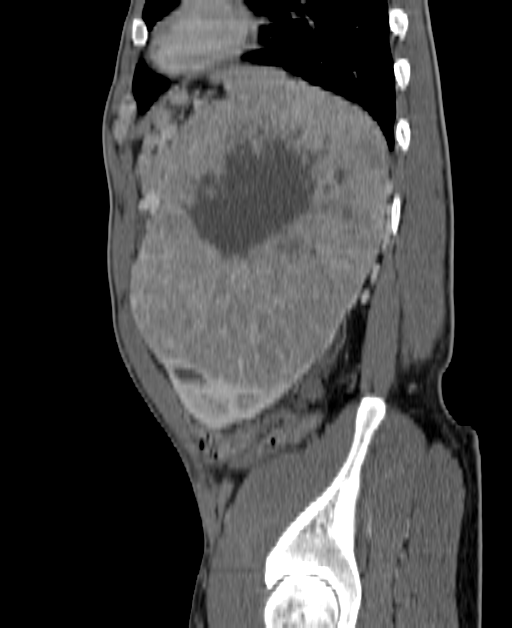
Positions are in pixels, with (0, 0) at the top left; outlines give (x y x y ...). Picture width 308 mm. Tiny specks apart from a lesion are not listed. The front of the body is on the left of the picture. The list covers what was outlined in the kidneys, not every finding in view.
FINDINGS:
1. The left kidney is seen; outline (199 374 206 379 218 379 224 383 236 384 244 389 269 389 278 384 286 384 289 386 277 402 255 417 246 418 227 428 209 428 197 422 184 406 174 387 172 376 189 379).
2. The region outlined for the mass in the left kidney is seen; outline (291 80 302 80 306 84 316 85 320 88 327 90 351 103 359 106 378 126 390 156 388 172 390 192 384 215 385 236 375 262 352 307 339 324 337 332 331 343 307 372 294 383 278 383 269 388 244 388 236 383 224 383 218 378 206 378 200 373 195 373 189 378 176 377 170 370 158 362 155 354 144 341 136 323 132 290 133 284 138 280 150 289 149 297 159 304 165 302 173 297 176 285 185 282 189 271 186 261 193 257 196 252 195 245 189 237 191 231 182 221 174 228 166 227 168 215 175 212 178 206 163 197 159 187 162 177 159 156 168 147 179 125 197 106 207 104 211 100 221 100 229 95 263 95 270 90 278 89).
IMPRESSION: The mass in the left kidney proved to be chromophobe renal cell carcinoma.
Contrast-enhanced CT, sagittal reformat, soft-tissue window (W 450, L 110).